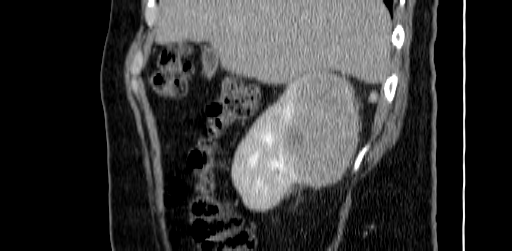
Contrast-enhanced CT (delayed phase), sagittal reformat, soft-tissue window.
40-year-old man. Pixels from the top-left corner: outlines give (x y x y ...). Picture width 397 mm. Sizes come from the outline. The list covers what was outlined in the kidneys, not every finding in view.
[{"finding": "right kidney", "outline": "(315 71 298 90 288 118 277 135 281 153 297 182 279 205 266 211 252 211 244 205 231 179 235 151 252 123 278 99 285 86 303 74)"}, {"finding": "region outlined for the mass in the right kidney", "outline": "(318 71 331 71 346 78 353 87 360 117 359 139 349 166 338 182 316 189 298 182 281 153 278 135 302 85)"}]
Tissue diagnosis of the mass in the right kidney: renal cell carcinoma of the clear cell type.